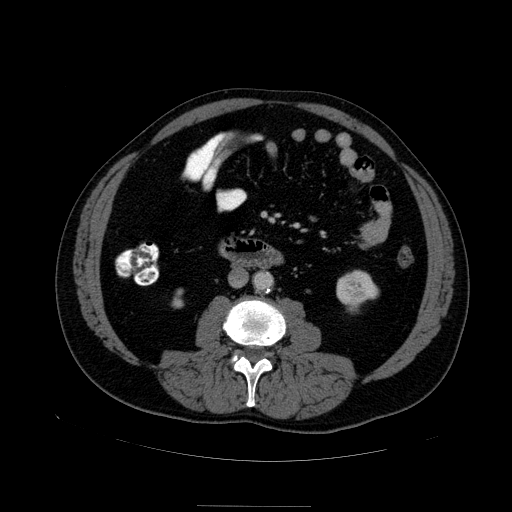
Picture 1: Axial slice of a contrast-enhanced CT, soft-tissue window.
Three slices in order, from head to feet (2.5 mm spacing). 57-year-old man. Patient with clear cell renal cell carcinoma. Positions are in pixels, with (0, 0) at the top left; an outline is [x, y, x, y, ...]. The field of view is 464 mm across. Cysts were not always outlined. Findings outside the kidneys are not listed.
Right kidney: 1.9 × 1.2 cm; outline [178, 289, 181, 289, 183, 291, 181, 298, 183, 300, 183, 305, 179, 308, 174, 308, 171, 305, 171, 301, 176, 291]. The picture shows the left kidney, 4.1 × 4.0 cm; outline [360, 270, 367, 272, 371, 276, 372, 280, 379, 289, 379, 295, 375, 299, 368, 299, 361, 305, 358, 313, 353, 314, 348, 312, 337, 297, 336, 284, 339, 277, 347, 272].
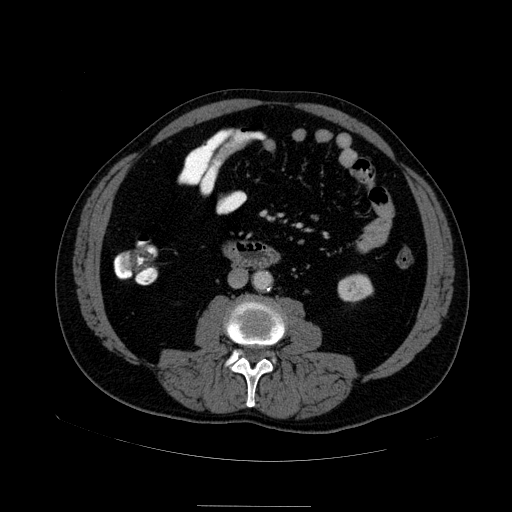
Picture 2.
The left kidney is seen (3.4 × 2.9 cm); outline [358, 272, 366, 274, 373, 287, 372, 295, 354, 303, 344, 301, 339, 298, 337, 288, 340, 279].
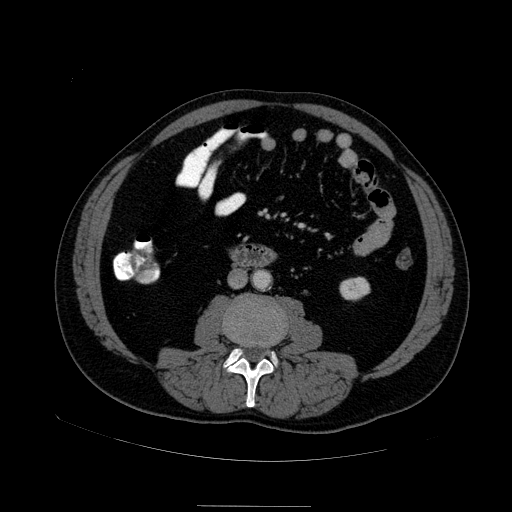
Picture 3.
Left kidney: 2.9 × 2.3 cm; outline [362, 276, 367, 279, 370, 291, 367, 295, 363, 296, 360, 299, 344, 299, 340, 294, 339, 286, 341, 281, 350, 277].